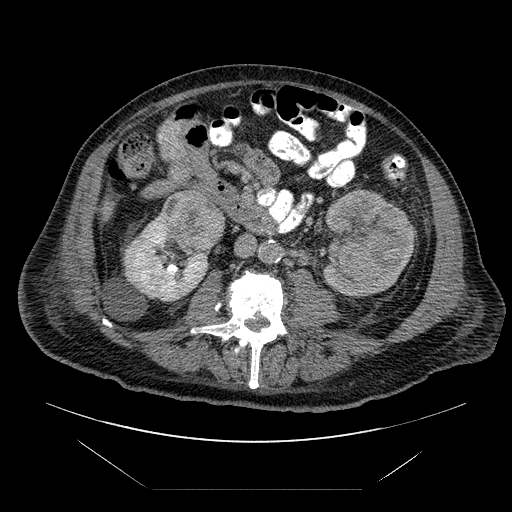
Picture 1: Axial slice of a contrast-enhanced CT, soft-tissue window (W 360, L 60).
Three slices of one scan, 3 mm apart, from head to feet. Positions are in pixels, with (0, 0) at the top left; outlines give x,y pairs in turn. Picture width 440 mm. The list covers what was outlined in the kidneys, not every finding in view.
A right renal cyst is seen (44 mm in long axis); outline (119,277,139,288,147,301,147,308,140,318,134,320,119,320,110,317,105,311,102,291,104,283,107,279). The right kidney is seen; outline (160,213,168,238,188,251,209,251,209,265,200,283,185,296,170,302,146,297,136,285,126,279,122,262,127,245). A right renal mass is seen (59 mm in long axis); outline (192,189,201,192,222,210,225,218,224,229,217,243,209,250,188,250,168,238,167,225,161,214,168,196). The picture shows the left kidney, outline (364,189,373,191,384,199,377,210,377,216,367,222,364,220,356,223,343,237,336,252,340,273,364,296,356,297,334,290,326,283,323,270,329,261,333,233,326,224,326,213,340,197,353,190). The picture shows a left renal cyst, 84 mm in long axis; outline (385,200,404,210,414,226,413,251,394,284,384,291,364,295,340,273,337,252,343,238,356,223,367,223,377,216,377,210).
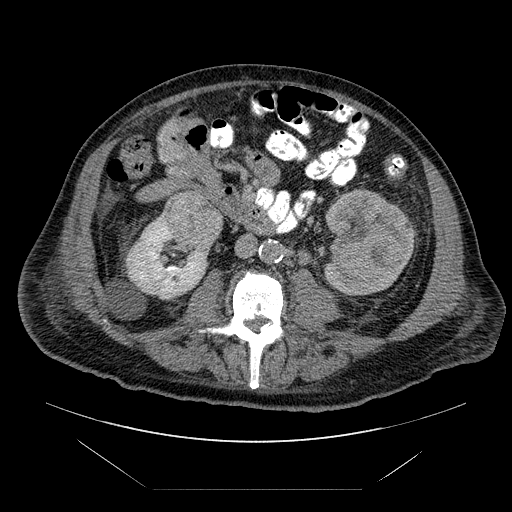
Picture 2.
A right renal cyst is seen (41 mm in long axis); outline (114,278,126,280,138,287,147,299,145,310,139,318,132,319,117,318,111,312,107,311,104,294,107,282). The picture shows the right kidney, 75 × 73 mm; outline (162,214,168,230,180,243,209,251,208,265,200,282,192,290,169,300,142,292,128,279,125,265,127,251,141,231). The picture shows a right renal mass, 57 × 44 mm; outline (186,190,197,191,222,214,220,236,209,249,190,247,173,236,162,213,170,196). The picture shows the left kidney, outline (355,189,373,191,381,197,378,211,371,216,363,216,354,223,335,254,340,273,360,295,349,295,333,288,327,282,324,270,330,260,330,246,333,238,326,223,326,212,340,196). A left renal cyst is seen (86 × 61 mm); outline (382,197,400,208,412,222,414,228,413,249,408,263,392,285,381,291,362,294,340,273,336,254,354,223,363,216,371,217,378,212).
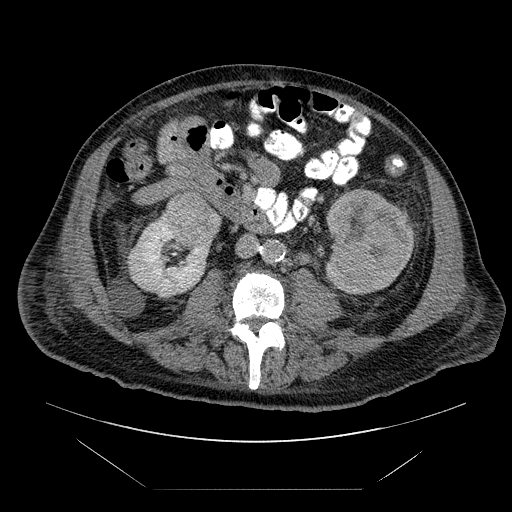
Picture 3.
A right renal cyst is seen (38 mm in long axis); outline (125,279,145,296,144,306,138,316,122,317,110,307,107,288,111,280). The right kidney is seen (75 mm in long axis); outline (162,214,175,236,183,243,210,245,205,270,199,282,188,291,169,298,159,298,154,293,142,290,129,277,127,269,128,253,142,230). The picture shows a right renal mass, 53 × 40 mm; outline (188,191,195,192,221,216,219,230,209,245,189,245,175,236,163,214,171,196). The picture shows the left kidney, outline (355,189,365,189,381,195,379,203,374,208,362,210,356,216,335,255,340,272,358,293,355,294,340,290,326,277,326,264,332,252,333,240,326,223,326,215,333,203,342,194). The picture shows a left renal cyst, 86 × 60 mm; outline (382,197,408,216,413,228,413,248,408,263,391,284,383,289,361,294,340,272,336,255,356,216,367,208,375,208).